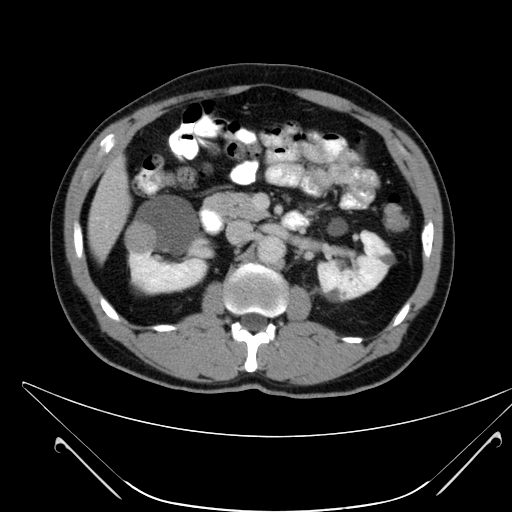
Contrast-enhanced CT (venous phase), axial slice, soft-tissue window (W 350, L 50).
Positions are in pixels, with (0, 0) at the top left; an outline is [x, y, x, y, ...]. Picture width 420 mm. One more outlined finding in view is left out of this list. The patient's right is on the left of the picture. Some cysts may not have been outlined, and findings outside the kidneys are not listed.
- Outer part of the cyst in the right kidney: 1.4 × 0.7 cm; outline [131, 283, 139, 286, 144, 293, 141, 294, 134, 293]
- Right renal mass: 3.1 × 2.7 cm, averaging 70 HU; outline [131, 222, 144, 222, 155, 230, 156, 251, 153, 250, 145, 254, 137, 254, 127, 250, 124, 242, 125, 229]
- Right kidney: outline [199, 235, 208, 265, 202, 282, 180, 292, 145, 294, 140, 286, 131, 282, 127, 261, 129, 252, 145, 255, 154, 251, 174, 260, 173, 256, 184, 256, 183, 253]
- Cyst in the middle part of the left kidney (no. 1): 1.8 cm in long axis; outline [336, 287, 339, 288, 341, 292, 345, 292, 346, 294, 345, 295, 341, 296, 340, 300, 338, 302, 332, 302, 326, 299, 325, 294, 328, 291]
- Left kidney: 6.7 cm in long axis; outline [363, 230, 373, 232, 385, 241, 391, 251, 378, 256, 379, 261, 389, 267, 383, 280, 375, 289, 346, 301, 340, 301, 341, 296, 346, 295, 346, 292, 341, 292, 336, 286, 324, 294, 318, 281, 316, 267, 317, 261, 324, 260, 324, 249, 327, 246, 334, 246, 361, 253, 361, 243, 359, 239, 353, 240, 353, 236]
- Cyst in the middle part of the left kidney (no. 2): 1.4 × 1.1 cm, averaging 30 HU; outline [386, 253, 392, 253, 395, 261, 390, 265, 385, 264, 379, 260, 379, 255]
Pathology of the right renal mass: papillary RCC.